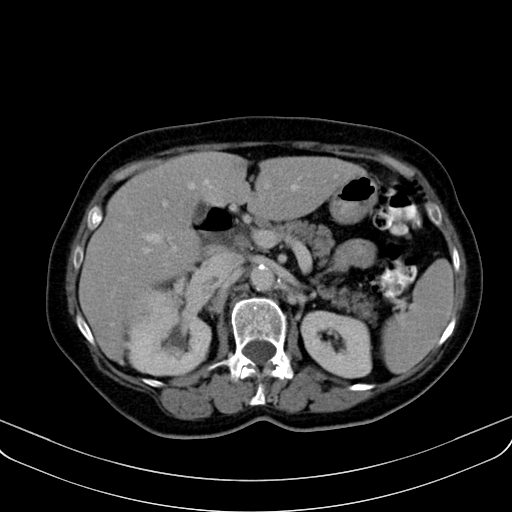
Venous-phase CT, axial slice, soft-tissue window (W 400, L 90).
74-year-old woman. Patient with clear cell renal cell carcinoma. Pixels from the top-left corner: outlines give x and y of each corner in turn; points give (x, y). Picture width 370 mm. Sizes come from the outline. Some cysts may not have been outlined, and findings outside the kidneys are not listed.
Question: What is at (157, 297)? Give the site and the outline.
Answer: Edge of the mass in the right kidney, 3.0 × 1.3 cm; <outline>153 290 167 291 170 292 175 296 178 302 179 303 179 305 175 308 171 308 165 306 160 302 149 302 146 306 148 310 148 312 145 314 140 314 142 308 142 305 140 301 146 295 148 292</outline>.
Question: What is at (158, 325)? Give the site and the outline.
Answer: Right kidney, 6.4 × 5.7 cm; <outline>149 303 160 303 170 309 179 306 197 310 198 317 211 328 212 335 207 357 192 371 175 376 154 376 142 373 131 366 127 345 130 338 129 330 136 317 148 313 146 306</outline>.
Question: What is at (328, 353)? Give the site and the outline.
Answer: Left kidney, 6.2 × 4.3 cm; <outline>321 310 363 322 371 347 369 373 356 378 341 377 327 371 312 358 305 348 301 323 306 313</outline>.